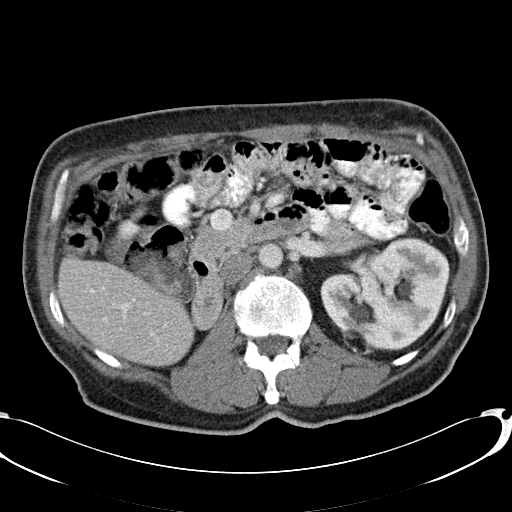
Picture 1: Axial slice of a venous-phase CT, soft-tissue window (W 350, L 50).
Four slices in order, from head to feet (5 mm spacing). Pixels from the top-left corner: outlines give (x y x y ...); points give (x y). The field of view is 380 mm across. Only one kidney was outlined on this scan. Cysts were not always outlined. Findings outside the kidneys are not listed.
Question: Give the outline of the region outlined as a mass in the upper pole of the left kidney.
Answer: Outline (349 328 353 328 357 329 361 335 354 338 348 338 346 341 344 338 343 333 345 330).
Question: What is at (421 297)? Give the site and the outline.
Answer: Left kidney, 9.8 × 7.3 cm; outline (420 239 445 256 449 269 439 310 427 329 405 347 381 349 368 345 356 328 350 327 343 331 335 325 322 302 320 290 323 281 334 275 355 274 354 264 358 259 383 250 395 240).
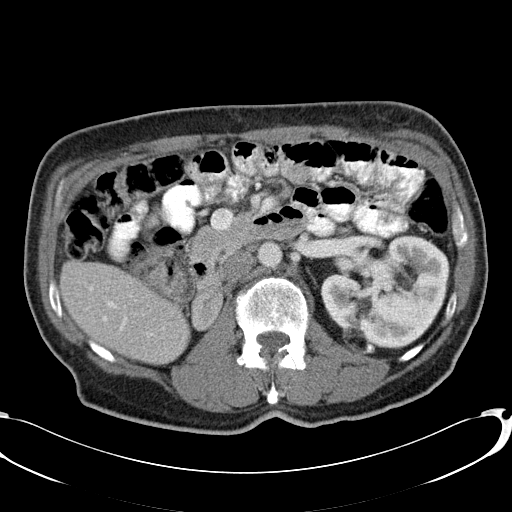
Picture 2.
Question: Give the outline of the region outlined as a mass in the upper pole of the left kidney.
Answer: Outline (348 327 358 327 363 330 364 337 352 337 346 342 343 334 344 329).
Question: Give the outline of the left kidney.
Answer: Outline (398 237 422 238 445 256 448 275 440 308 417 339 401 347 382 347 368 342 358 326 343 328 328 313 321 295 321 286 326 277 336 274 347 275 362 287 370 279 361 273 362 265 372 258 382 257 391 242), 9.8 × 7.4 cm.
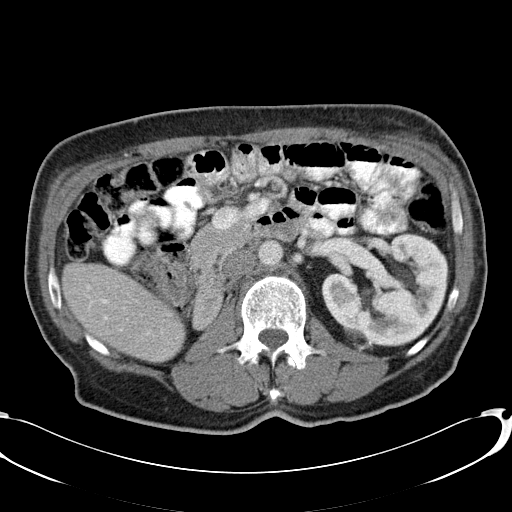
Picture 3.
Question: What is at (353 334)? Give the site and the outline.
Answer: Region outlined as a mass in the upper pole of the left kidney; outline (347 328 358 329 363 332 365 338 358 339 357 342 355 343 348 339 345 330).
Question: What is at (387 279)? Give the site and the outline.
Answer: Left kidney (part 1 of 2), 1.9 × 1.2 cm; outline (375 263 378 263 390 276 391 281 377 284 369 274 369 267).
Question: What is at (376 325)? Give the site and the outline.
Answer: Left kidney (part 2 of 2); outline (403 234 423 237 435 244 444 255 447 278 440 308 417 337 399 345 379 345 369 342 361 330 345 328 334 319 322 295 322 285 326 277 340 274 349 277 357 287 364 307 377 316 378 313 372 306 376 293 400 288 412 293 417 286 410 261 397 261 391 255 393 238).
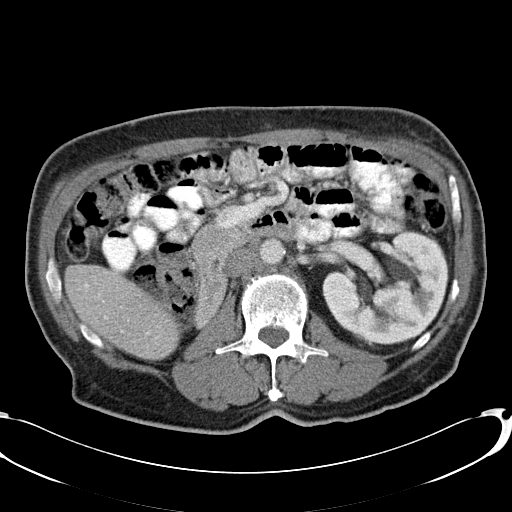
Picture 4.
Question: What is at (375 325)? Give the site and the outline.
Answer: Left kidney; outline (408 231 434 240 444 255 447 280 438 311 420 333 400 342 376 343 366 340 336 320 322 290 328 274 344 273 355 284 362 305 373 307 373 296 380 289 403 283 412 292 419 286 418 271 411 259 406 256 400 259 393 254 394 236).